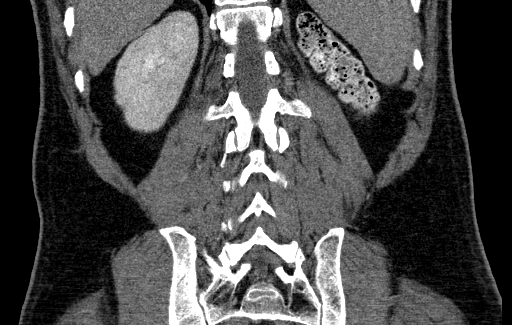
Delayed-phase CT, coronal reformat, soft-tissue window (W 450, L 110).
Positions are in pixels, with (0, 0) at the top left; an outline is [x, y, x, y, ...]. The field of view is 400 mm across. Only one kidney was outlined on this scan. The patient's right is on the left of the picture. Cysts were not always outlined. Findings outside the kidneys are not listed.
Right kidney: 101 mm in long axis; outline [188, 12, 195, 18, 198, 44, 180, 96, 156, 129, 147, 131, 135, 129, 126, 121, 115, 98, 114, 77, 117, 64, 128, 45, 148, 28, 170, 13].